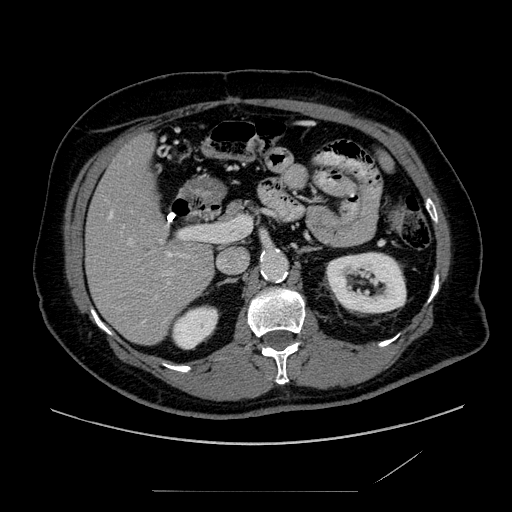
Picture 1: Axial slice of a contrast-enhanced CT, soft-tissue window (W 400, L 90).
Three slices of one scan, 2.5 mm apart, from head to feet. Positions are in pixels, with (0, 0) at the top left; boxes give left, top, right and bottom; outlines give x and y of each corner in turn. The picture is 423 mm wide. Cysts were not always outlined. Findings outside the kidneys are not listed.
FINDINGS:
1. The picture shows the right kidney, 45 mm in long axis, averaging 180 HU; <outline>202 305 214 307 218 312 218 319 210 336 192 349 182 349 173 343 173 323 184 311</outline>.
2. The picture shows the left kidney, 72 × 53 mm; <outline>365 252 381 252 398 261 404 277 404 304 396 309 378 313 348 310 340 305 330 289 326 273 328 262 342 256</outline>.
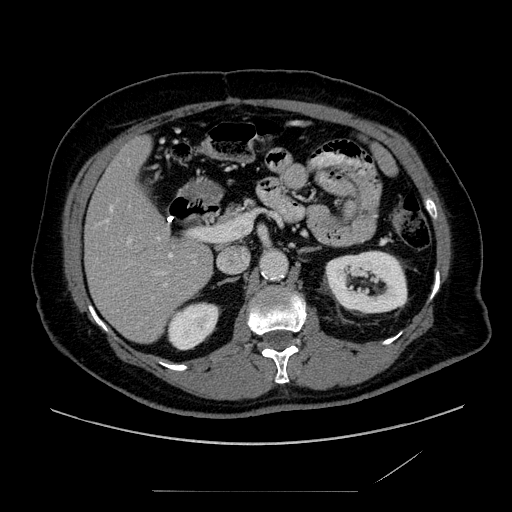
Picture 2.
FINDINGS:
1. Right kidney: 50 × 33 mm, mean 180 HU; <outline>197 302 212 303 217 306 218 319 209 336 191 349 177 349 173 347 168 339 168 324 176 311</outline>.
2. The left kidney (part 1 of 2) is seen (5 × 2 mm); <box>361 281 366 283</box>.
3. The left kidney (part 2 of 2) is seen (73 × 54 mm, about 170 HU); <outline>371 251 386 252 398 259 403 270 407 300 400 307 383 312 366 313 346 309 330 290 325 273 327 263 345 255</outline>.
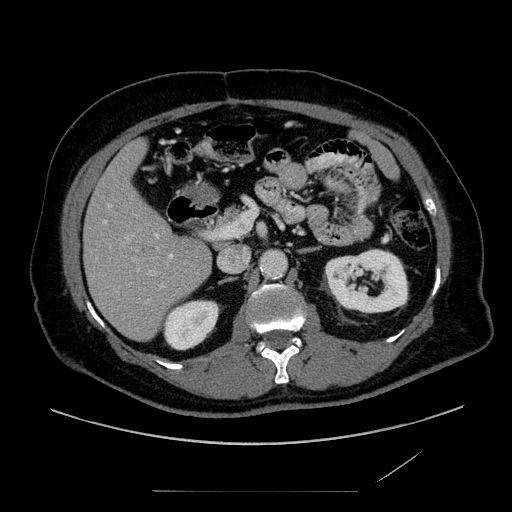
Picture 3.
FINDINGS:
1. The picture shows the right kidney, 53 × 36 mm, about 185 HU; <outline>187 301 215 301 219 311 213 329 201 342 188 349 174 349 167 344 163 329 169 311</outline>.
2. Left kidney: 74 mm in long axis, averaging 170 HU; <outline>373 249 396 255 402 264 408 283 408 298 403 305 391 310 369 313 347 309 336 300 325 273 328 261</outline>.